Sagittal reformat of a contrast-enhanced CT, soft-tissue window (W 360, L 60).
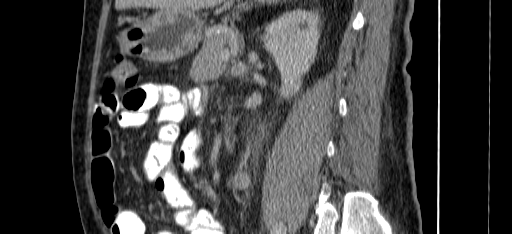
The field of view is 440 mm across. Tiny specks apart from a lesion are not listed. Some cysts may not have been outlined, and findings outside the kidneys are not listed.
| Finding | Details |
|---|---|
| Outer part of the cyst in the left kidney (no. 1) | 20 × 16 mm |
| Left kidney | 82 mm in long axis, mean 95 HU |
| Cyst in the left kidney (no. 2) | 8 mm in long axis |